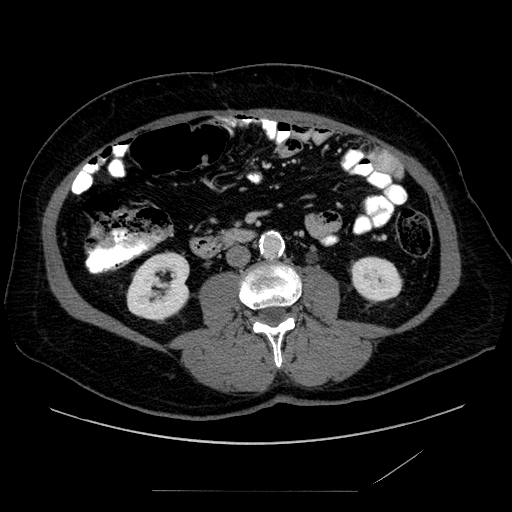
Picture 1: Axial slice of a contrast-enhanced CT, soft-tissue window (W 400, L 90).
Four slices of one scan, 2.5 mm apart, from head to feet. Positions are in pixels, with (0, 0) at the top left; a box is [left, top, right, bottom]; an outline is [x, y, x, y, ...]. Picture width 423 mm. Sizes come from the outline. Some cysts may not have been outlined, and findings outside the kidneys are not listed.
[{"finding": "right kidney", "details": "63 × 50 mm", "outline": "[177, 253, 185, 258, 189, 267, 185, 282, 189, 296, 182, 308, 165, 319, 157, 320, 135, 315, 128, 309, 126, 294, 135, 271, 143, 261, 155, 254]"}, {"finding": "left kidney", "details": "45 × 37 mm, about 185 HU", "outline": "[365, 257, 377, 257, 392, 262, 402, 282, 398, 295, 387, 300, 365, 299, 353, 285, 352, 264]"}]
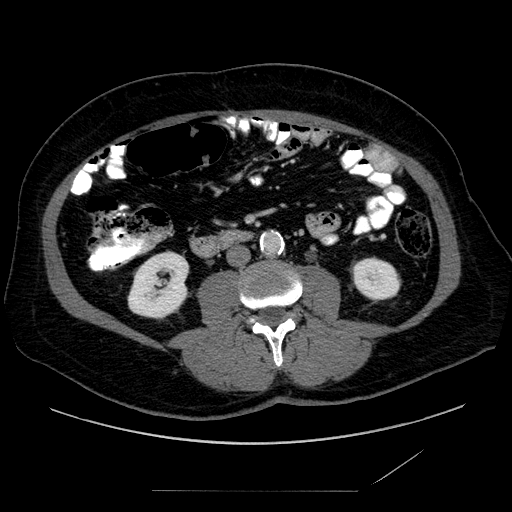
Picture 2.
[{"finding": "right kidney", "details": "63 × 49 mm, about 175 HU", "outline": "[174, 252, 182, 255, 189, 266, 184, 281, 187, 290, 186, 298, 178, 310, 161, 319, 134, 313, 128, 307, 127, 297, 135, 271, 155, 254]"}, {"finding": "left kidney", "details": "43 × 35 mm, about 185 HU", "outline": "[367, 258, 376, 258, 387, 261, 398, 273, 400, 284, 397, 294, 382, 300, 372, 300, 363, 295, 357, 290, 353, 280, 354, 264]"}]
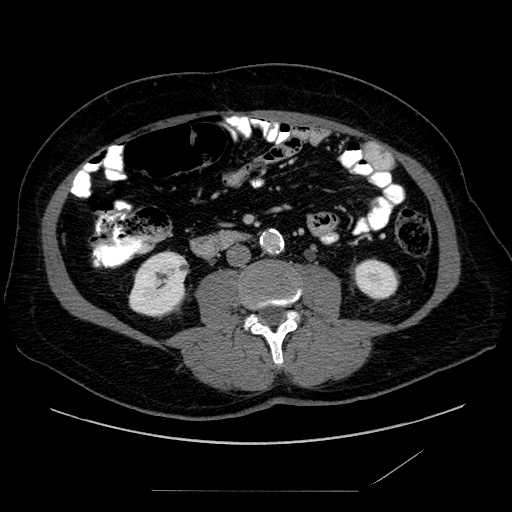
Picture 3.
[{"finding": "right kidney", "details": "61 × 46 mm, mean 180 HU", "outline": "[175, 252, 182, 255, 188, 264, 182, 263, 178, 266, 179, 270, 189, 270, 183, 281, 185, 291, 182, 302, 172, 311, 159, 317, 144, 315, 132, 310, 129, 306, 129, 295, 136, 270, 143, 261, 154, 254]"}, {"finding": "cyst in the lower pole of the right kidney", "details": "9 × 7 mm", "box": "[179, 263, 188, 270]"}, {"finding": "left kidney", "details": "40 × 32 mm, mean 180 HU", "outline": "[373, 259, 388, 263, 398, 277, 398, 286, 395, 293, 387, 298, 375, 299, 360, 291, 355, 280, 355, 268, 361, 261]"}]
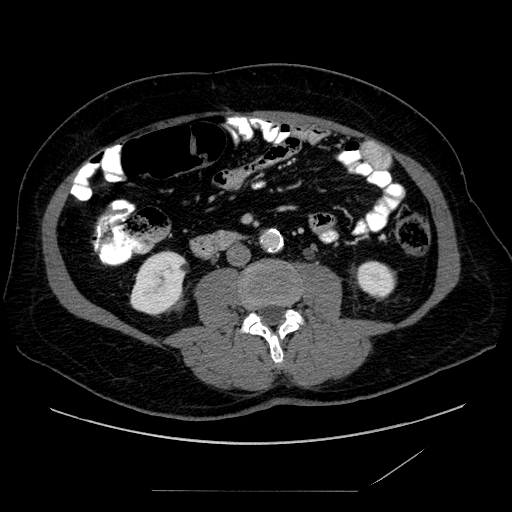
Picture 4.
[{"finding": "right kidney", "details": "60 × 43 mm, mean 185 HU", "outline": "[165, 251, 182, 256, 186, 261, 179, 266, 185, 273, 181, 298, 170, 309, 154, 315, 133, 309, 130, 297, 136, 274, 143, 261, 153, 254]"}, {"finding": "cyst in the lower pole of the right kidney", "details": "9 mm in long axis, mean 5 HU", "box": "[180, 262, 189, 272]"}, {"finding": "left kidney", "details": "35 × 28 mm, averaging 180 HU", "outline": "[367, 261, 377, 261, 388, 266, 395, 277, 395, 285, 388, 296, 384, 297, 374, 297, 360, 289, 357, 278, 357, 272, 360, 264]"}]